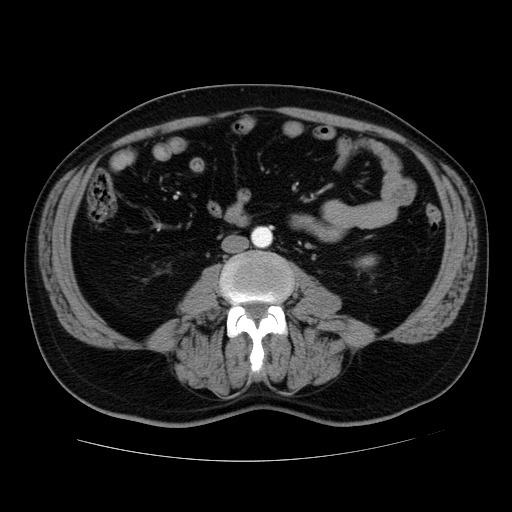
Contrast-enhanced CT, axial slice, soft-tissue window (W 350, L 50).
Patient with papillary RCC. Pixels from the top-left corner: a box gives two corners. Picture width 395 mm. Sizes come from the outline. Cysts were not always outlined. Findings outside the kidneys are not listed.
Left kidney: 16 mm in long axis, about 40 HU; box x1=356 y1=255 x2=375 y2=267.